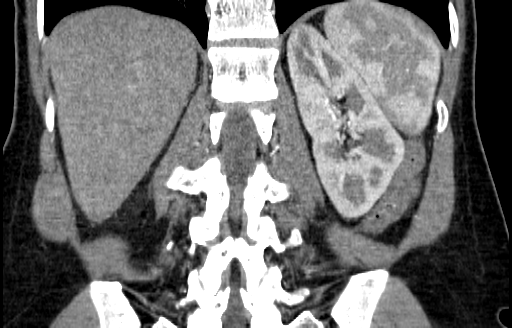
Arterial-phase CT, coronal reformat, soft-tissue window (W 350, L 50).
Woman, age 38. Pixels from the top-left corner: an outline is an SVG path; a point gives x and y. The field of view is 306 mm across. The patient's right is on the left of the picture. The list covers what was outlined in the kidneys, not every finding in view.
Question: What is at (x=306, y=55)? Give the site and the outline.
Answer: Left kidney; outline M296 23L313 27L332 49L354 69L403 140L402 160L387 187L367 212L358 218H345L337 212L317 172L312 138L301 118L287 61V41L292 25Z.